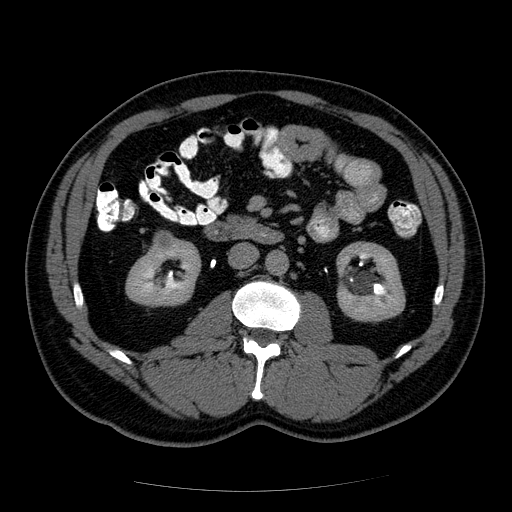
Picture 1: Delayed-phase CT, axial slice, soft-tissue window.
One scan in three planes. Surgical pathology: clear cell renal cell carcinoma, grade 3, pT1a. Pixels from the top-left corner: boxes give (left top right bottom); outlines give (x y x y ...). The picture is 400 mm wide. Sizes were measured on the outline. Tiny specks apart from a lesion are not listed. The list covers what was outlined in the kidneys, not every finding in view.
FINDINGS:
1. The right kidney is seen (66 × 50 mm); outline (176 238 190 242 197 248 201 267 190 299 173 306 151 307 127 297 125 290 127 276 135 261 150 247 157 253 169 252).
2. The picture shows a mass in the right kidney, 20 × 19 mm; outline (159 229 169 231 174 237 172 247 169 251 158 252 152 249 153 238).
3. Cyst in the left kidney: 16 × 9 mm; outline (361 273 366 273 367 277 365 282 370 286 370 290 361 291 358 288 358 276).
4. The picture shows the left kidney, 68 × 56 mm; outline (357 241 372 242 386 248 396 258 405 298 404 307 396 316 376 322 353 320 342 311 336 296 338 275 336 259 339 252 349 244).
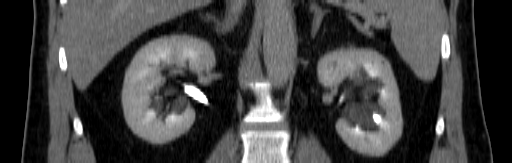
Picture 2: Contrast-enhanced CT (delayed phase), coronal reformat, soft-tissue window (W 450, L 110).
FINDINGS:
1. Right kidney (part 1 of 2): 93 mm in long axis; outline (183 32 204 39 213 48 215 65 204 82 197 82 195 74 187 70 184 75 178 73 167 77 158 90 164 107 182 95 181 83 191 83 199 91 196 98 186 97 195 113 191 127 166 143 150 143 136 136 125 120 121 103 125 71 135 52 146 42 162 35 178 35).
2. The picture shows the right kidney (part 2 of 2), 10 × 6 mm; box (164 89 175 95).
3. Left kidney: 93 × 57 mm; outline (351 45 354 48 370 48 389 62 398 89 402 129 394 145 384 155 365 156 355 152 337 133 337 119 348 103 361 104 365 87 353 87 350 98 340 101 341 93 352 85 350 80 345 79 336 95 330 95 317 76 318 61 325 52).
4. A cyst in the left kidney is seen (13 × 10 mm); outline (362 109 366 109 370 115 369 123 367 124 360 123 357 117 358 113).
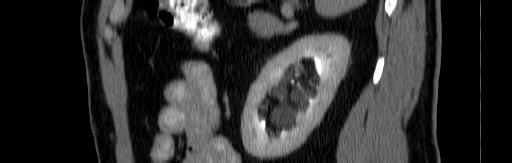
Picture 3: Delayed-phase CT, sagittal reformat, soft-tissue window.
FINDINGS:
1. A cyst in the left kidney is seen (16 mm in long axis); outline (282 109 287 109 291 112 292 117 288 123 281 127 275 123 273 119 278 117 279 112).
2. The left kidney is seen; outline (314 32 337 32 345 36 350 43 349 63 345 76 318 126 311 131 304 143 285 156 261 159 247 152 241 135 241 115 252 83 264 63 276 52 304 35).
In three dimensions the cyst in the left kidney is 16 × 9 × 15 mm (long axis, short axis, height), with a volume near 1.1 mL.